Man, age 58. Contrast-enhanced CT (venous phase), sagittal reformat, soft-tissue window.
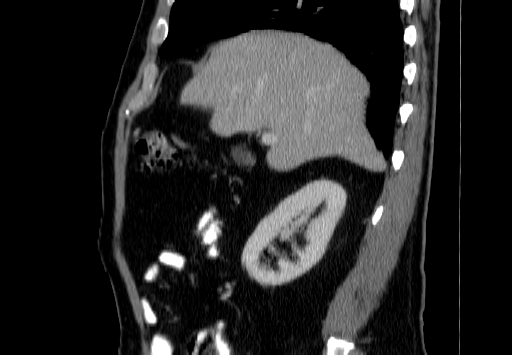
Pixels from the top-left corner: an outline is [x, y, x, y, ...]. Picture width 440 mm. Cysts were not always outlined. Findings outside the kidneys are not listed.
[{"finding": "right kidney", "outline": "[327, 178, 341, 184, 346, 193, 346, 206, 324, 255, 317, 264, 298, 278, 273, 287, 265, 287, 251, 278, 243, 264, 242, 254, 247, 239, 261, 218, 288, 195, 312, 180]"}]